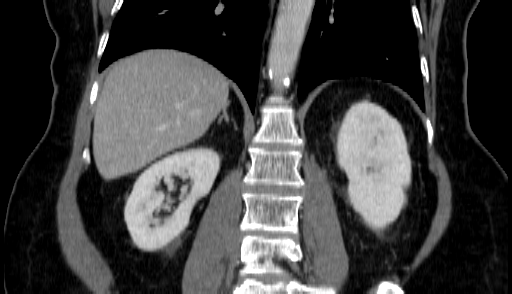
Contrast-enhanced CT, coronal reformat, soft-tissue window (W 400, L 90).
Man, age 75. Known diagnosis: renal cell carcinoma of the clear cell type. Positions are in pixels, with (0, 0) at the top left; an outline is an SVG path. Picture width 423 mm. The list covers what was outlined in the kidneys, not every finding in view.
The picture shows the right kidney, 103 mm in long axis; outline M185 149H212L218 155L219 169L209 193L194 204L189 223L183 232L159 251H143L133 244L124 220V207L138 175L155 161Z. The picture shows the left kidney, 112 mm in long axis, mean 180 HU; outline M358 100L377 103L397 119L407 142L411 164V180L406 205L398 218L382 232H374L366 226L350 205L347 195L348 179L336 160L337 133L342 118L350 103Z.